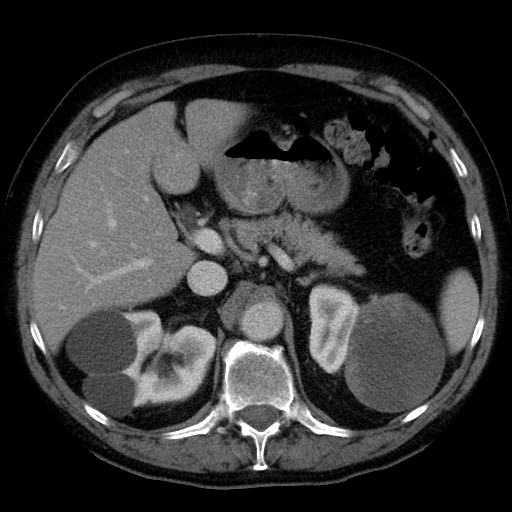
Picture 1: Venous-phase CT, axial slice, soft-tissue window (W 450, L 110).
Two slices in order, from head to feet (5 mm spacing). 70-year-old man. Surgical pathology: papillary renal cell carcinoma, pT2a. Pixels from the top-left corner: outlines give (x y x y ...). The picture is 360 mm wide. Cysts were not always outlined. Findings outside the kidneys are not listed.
FINDINGS:
1. Right renal cyst or adjoining cysts: 7.7 cm in long axis; outline (101 309 122 312 135 333 137 353 124 371 135 382 135 395 130 413 122 416 108 414 86 401 83 384 88 374 72 361 66 346 68 335 76 323 91 312).
2. Right kidney: 7.7 × 7.3 cm; outline (123 311 155 311 164 327 170 327 175 331 189 324 202 327 213 335 213 355 201 385 192 396 178 401 133 406 136 382 124 371 133 361 138 344 134 327).
3. The picture shows the left kidney, 6.4 cm in long axis; outline (320 284 345 289 361 304 349 332 345 361 340 370 331 373 326 372 312 358 308 347 309 293).
4. Mass in the left kidney: 8.5 × 6.9 cm; outline (403 293 425 309 433 319 444 342 444 365 436 386 425 400 407 410 379 411 359 402 347 384 343 369 348 342 360 305 373 295).
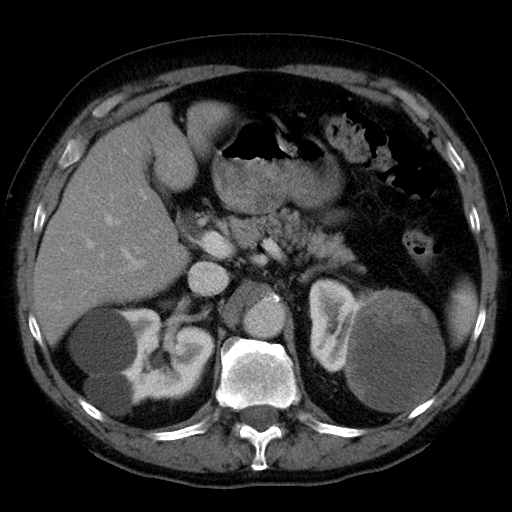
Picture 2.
FINDINGS:
1. Right renal cyst or adjoining cysts: 7.8 cm in long axis; outline (95 308 117 310 131 324 137 339 137 352 132 363 123 371 132 383 132 404 129 412 120 415 107 413 87 399 84 384 90 375 76 364 69 350 72 332 87 311).
2. Right kidney: 7.9 × 7.3 cm; outline (117 309 153 309 163 321 174 317 181 321 181 326 189 324 209 332 213 349 201 379 190 393 180 398 146 399 133 404 133 383 124 372 132 364 137 352 138 340 131 323).
3. The picture shows the left kidney, outline (325 278 336 280 355 293 377 291 370 294 355 312 347 338 345 364 342 369 332 372 327 371 311 356 309 348 309 292 311 284).
4. Mass in the left kidney: 8.8 cm in long axis; outline (385 289 410 293 430 309 445 352 441 378 433 394 411 410 402 412 373 409 358 400 350 389 343 369 355 312 370 294).